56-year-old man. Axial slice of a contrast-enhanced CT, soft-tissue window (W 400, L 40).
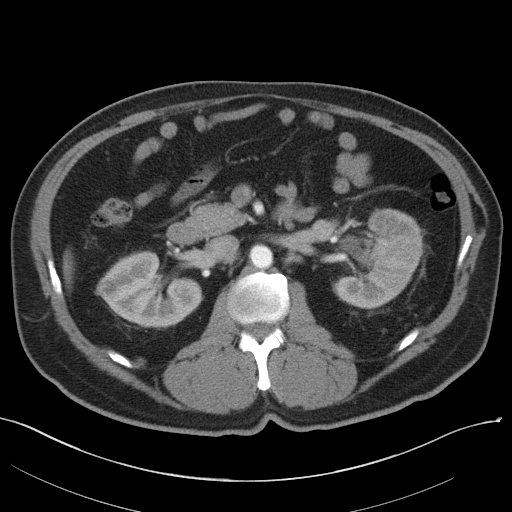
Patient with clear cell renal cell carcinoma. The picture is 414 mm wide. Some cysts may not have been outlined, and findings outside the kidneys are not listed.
- Right kidney: 84 × 61 mm, about 80 HU
- Outer part of the tumor in the left kidney (part 1 of 2): 6 × 2 mm
- Outer part of the tumor in the left kidney (part 2 of 2): 48 × 19 mm
- Left kidney: averaging 60 HU